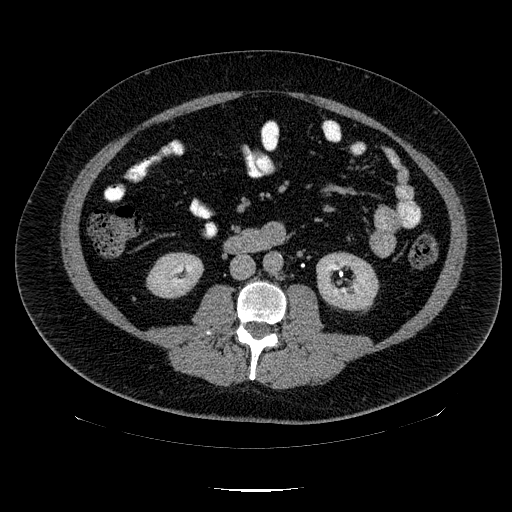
Picture 1: Contrast-enhanced CT, axial slice, soft-tissue window (W 360, L 60).
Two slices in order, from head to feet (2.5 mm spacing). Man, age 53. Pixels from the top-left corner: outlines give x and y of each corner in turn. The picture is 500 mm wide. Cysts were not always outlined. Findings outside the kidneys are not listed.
- Right kidney: 6.0 cm in long axis, mean 110 HU; <outline>183 252 200 258 203 271 197 282 185 294 166 298 154 295 146 286 148 273 155 261 165 254</outline>
- Left kidney: 6.9 cm in long axis, about 110 HU; <outline>335 252 345 252 370 264 379 287 369 309 341 309 325 302 317 286 316 266 321 257</outline>
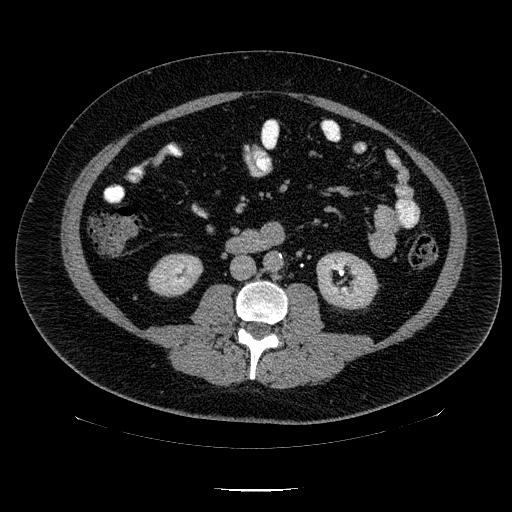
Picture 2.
- Right kidney: 5.8 × 4.2 cm, averaging 110 HU; <outline>168 254 190 254 200 259 203 268 193 286 177 296 161 296 150 290 148 275 158 260</outline>
- Left kidney: 6.7 cm in long axis, averaging 110 HU; <outline>343 251 369 264 379 285 369 306 364 309 346 309 323 299 316 269 322 257</outline>